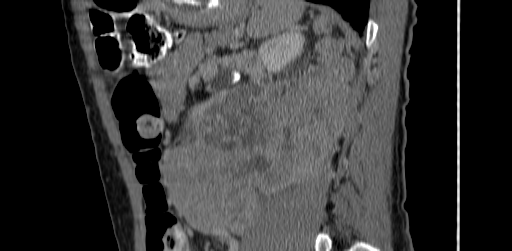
Sagittal reformat of a delayed-phase CT, soft-tissue window (W 450, L 110).
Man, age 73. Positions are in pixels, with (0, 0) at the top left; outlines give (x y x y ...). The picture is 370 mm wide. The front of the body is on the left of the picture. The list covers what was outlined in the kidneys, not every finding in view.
[{"finding": "left kidney (part 1 of 2)", "outline": "(231 54 237 55 233 63 248 74 248 77 242 74 240 82 232 82 232 64 224 63 205 74 198 82 192 81 202 64 217 62)"}, {"finding": "left kidney (part 2 of 2)", "details": "4.8 cm in long axis, averaging 135 HU", "outline": "(286 31 298 31 304 36 302 52 275 73 246 66 247 55 240 52 253 50 266 38)"}, {"finding": "mass in the left kidney", "details": "15.3 × 10.5 cm, mean 70 HU", "outline": "(238 54 245 54 247 56 246 66 261 69 273 74 274 78 279 74 312 71 345 85 348 90 348 112 343 127 335 135 334 150 325 158 319 174 305 181 295 182 276 193 263 194 262 208 255 224 240 236 231 234 224 238 216 234 203 234 190 227 169 203 167 190 161 181 160 166 166 151 179 144 186 136 187 111 194 104 209 98 214 89 220 86 220 83 211 82 204 79 205 74 223 64 230 64 232 82 246 82 248 73 233 63)"}]
Pathology of the mass in the left kidney: renal cell carcinoma of the clear cell type.